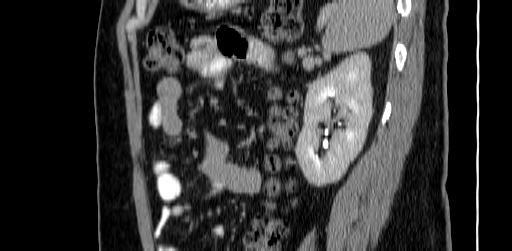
TECHNIQUE: Delayed-phase CT, sagittal reformat, soft-tissue window.
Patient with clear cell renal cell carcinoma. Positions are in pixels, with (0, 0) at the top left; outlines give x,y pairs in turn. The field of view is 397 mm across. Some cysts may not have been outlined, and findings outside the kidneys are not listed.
FINDINGS: Left kidney: 11.2 × 5.5 cm; outline (354,52,366,52,370,61,373,111,364,144,337,182,330,182,325,186,313,186,304,175,295,152,297,138,303,125,308,84).